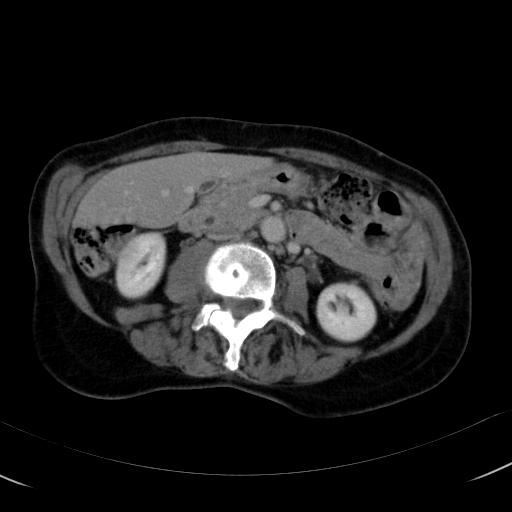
Picture 1: Axial slice of a venous-phase CT, soft-tissue window (W 450, L 110).
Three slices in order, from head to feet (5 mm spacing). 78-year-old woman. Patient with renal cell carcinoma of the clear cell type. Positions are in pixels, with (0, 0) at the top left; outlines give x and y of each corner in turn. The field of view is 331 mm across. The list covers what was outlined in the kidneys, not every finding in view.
FINDINGS:
1. The outer part of the right renal mass is seen (16 mm in long axis); <outline>133 239 135 251 128 258 118 259 119 249 126 241</outline>.
2. Right kidney: 48 mm in long axis, about 185 HU; <outline>159 232 166 243 165 268 159 281 145 296 126 298 119 294 115 283 117 259 128 259 135 251 132 238 137 234</outline>.
3. Left kidney: 42 × 38 mm; <outline>346 282 367 291 376 311 375 325 368 335 359 340 345 342 334 339 322 330 315 307 320 292 326 286</outline>.
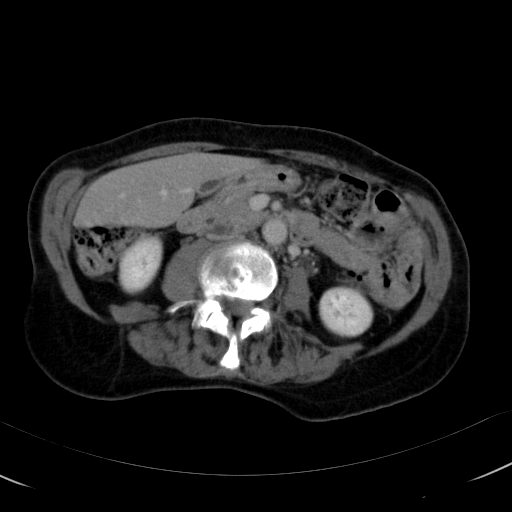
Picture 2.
FINDINGS:
1. Right kidney: 42 × 26 mm, about 185 HU; <outline>148 235 156 235 162 246 158 272 144 290 137 294 129 294 122 290 118 282 119 261 126 248 133 242</outline>.
2. The left kidney is seen (38 mm in long axis, mean 190 HU); <outline>335 286 348 286 360 291 372 309 371 324 367 331 354 337 340 337 328 331 319 315 322 293</outline>.
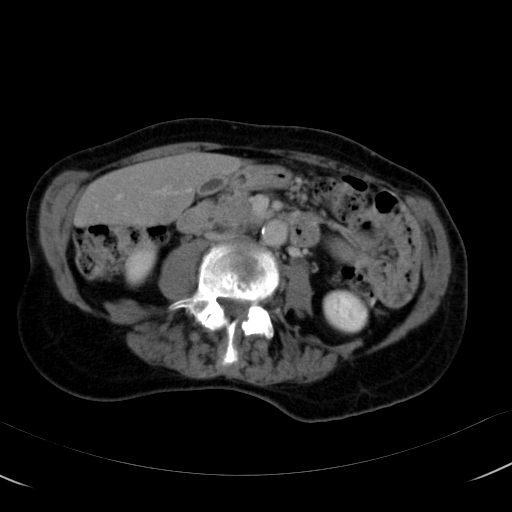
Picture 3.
FINDINGS:
1. Right kidney: 32 × 19 mm, mean 135 HU; <outline>152 244 157 249 157 258 151 274 142 284 137 287 130 287 126 283 123 274 125 261 134 248</outline>.
2. The left kidney is seen (34 × 27 mm, averaging 185 HU); <outline>345 289 360 296 368 311 367 326 359 332 344 333 328 325 322 312 322 300 329 291</outline>.